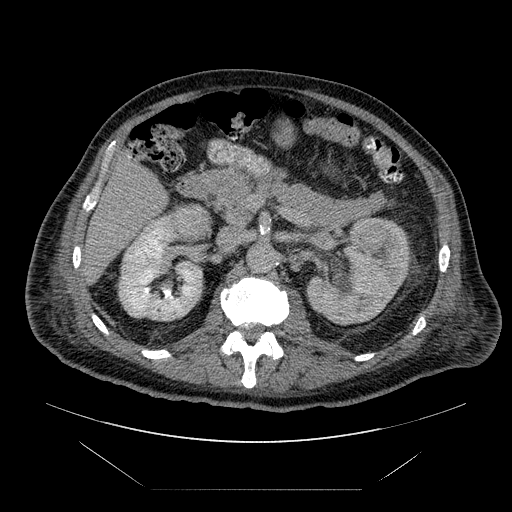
TECHNIQUE: Contrast-enhanced CT, axial slice, soft-tissue window.
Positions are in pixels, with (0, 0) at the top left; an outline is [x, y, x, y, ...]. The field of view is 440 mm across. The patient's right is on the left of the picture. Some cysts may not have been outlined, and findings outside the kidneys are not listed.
FINDINGS:
1. Right kidney: 9.1 × 7.5 cm; outline [160, 217, 167, 225, 169, 238, 179, 241, 176, 242, 177, 244, 182, 242, 189, 244, 193, 248, 202, 267, 203, 279, 200, 300, 184, 316, 170, 321, 132, 317, 123, 310, 117, 294, 120, 264, 124, 252, 148, 223].
2. The picture shows the outer part of the mass in the right kidney, 4.5 × 3.6 cm; outline [198, 203, 209, 211, 212, 221, 210, 235, 193, 243, 169, 238, 170, 231, 162, 216, 179, 204].
3. Edge of the left renal cyst: 2.0 × 1.5 cm; outline [343, 272, 349, 276, 352, 287, 352, 291, 347, 293, 340, 292, 333, 284, 333, 277, 339, 276].
4. The picture shows the left kidney, 10.4 × 6.6 cm; outline [369, 217, 391, 220, 400, 225, 407, 235, 409, 262, 406, 277, 385, 308, 369, 320, 345, 325, 334, 323, 314, 311, 306, 295, 306, 287, 312, 277, 325, 276, 342, 294, 348, 294, 353, 290, 346, 273, 342, 271, 339, 275, 333, 276, 333, 265, 338, 258, 344, 264, 345, 271, 348, 271, 347, 259, 342, 252, 354, 223].